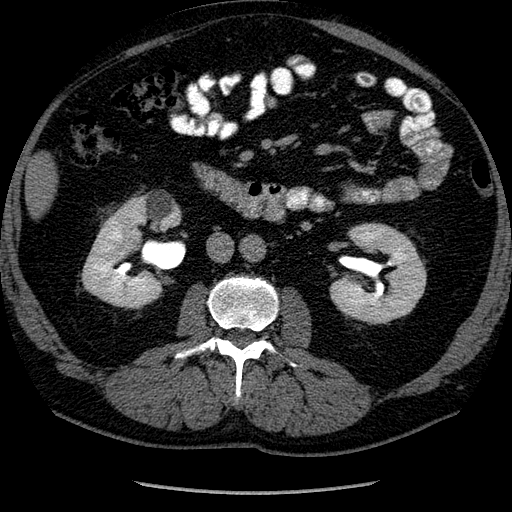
Picture 1: Contrast-enhanced CT (delayed phase), axial slice, soft-tissue window.
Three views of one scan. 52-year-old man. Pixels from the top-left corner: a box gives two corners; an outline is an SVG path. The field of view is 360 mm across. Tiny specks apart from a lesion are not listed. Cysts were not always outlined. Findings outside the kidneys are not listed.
[{"finding": "right kidney", "details": "90 × 64 mm", "outline": "M146 193V214L150 220L161 221L172 212L173 198L181 214L179 224L163 233L150 230L149 220L141 228L144 239L163 237L175 241L166 247L161 255L167 266L172 268L163 272L170 278L169 283L163 287L161 298L139 309H127L104 302L85 291L80 275L101 222L127 199Z"}, {"finding": "right renal cyst", "details": "23 mm in long axis", "outline": "M152 190H163L172 197L171 212L161 220L150 219L145 212V200L147 193Z"}, {"finding": "left kidney", "details": "74 mm in long axis", "outline": "M379 223L400 231L412 241L426 269L425 290L409 314L387 323L370 324L344 316L333 303L328 290L338 277L335 272L347 270L338 260L342 255L366 257L385 262L387 258L381 252H364L352 243L348 231L360 224Z"}]
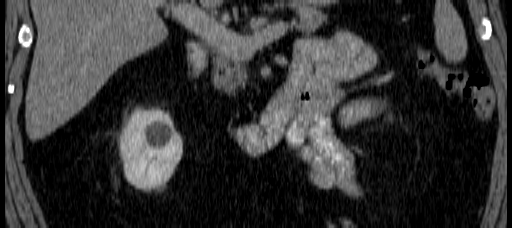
Picture 2: Contrast-enhanced CT (delayed phase), coronal reformat, soft-tissue window.
[{"finding": "right kidney", "details": "62 mm in long axis", "outline": "M135 107H158L166 111L182 139L181 156L172 176L164 187L156 191L135 188L124 177L117 139L124 118Z"}, {"finding": "right renal cyst", "details": "21 × 19 mm", "outline": "M152 121H161L169 125L172 129L170 141L167 143L162 148L158 149L152 148L147 145L145 138L144 128L145 125Z"}]
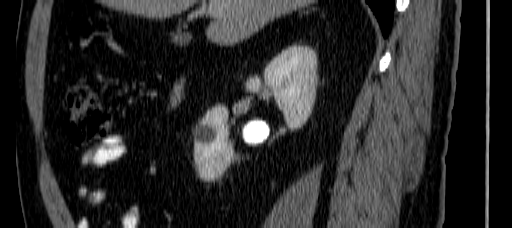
Picture 3: Sagittal reformat of a contrast-enhanced CT (delayed phase), soft-tissue window.
[{"finding": "right renal cyst", "details": "17 × 15 mm", "outline": "M195 125H210L215 132V137L213 141H196L193 133V129Z"}, {"finding": "right kidney (part 1 of 2)", "outline": "M253 97L249 108L240 114L229 128V137L234 140V149L239 157L238 162L235 160L217 180H202L197 176L194 166V140L200 143L213 142L216 133L210 125L201 124L199 122L207 110L218 103L224 104L229 116H233L232 107L241 106Z"}, {"finding": "right kidney (part 2 of 2)", "outline": "M293 43L311 47L317 55L318 83L314 106L301 127L276 136L270 141L260 125H253L246 132V141L250 143L247 145L238 129L246 122L260 118L270 125L273 135L285 122L273 100L268 102L258 98L254 91L255 82L247 79L255 75L260 76L268 61Z"}, {"finding": "outer part of the mass in the right kidney", "details": "8 mm in long axis", "box": "x1=246 y1=82 x2=255 y2=92"}]
Over the whole scan the right renal cyst measures 23 × 21 × 20 mm (long axis, short axis, height), about 4.7 mL.